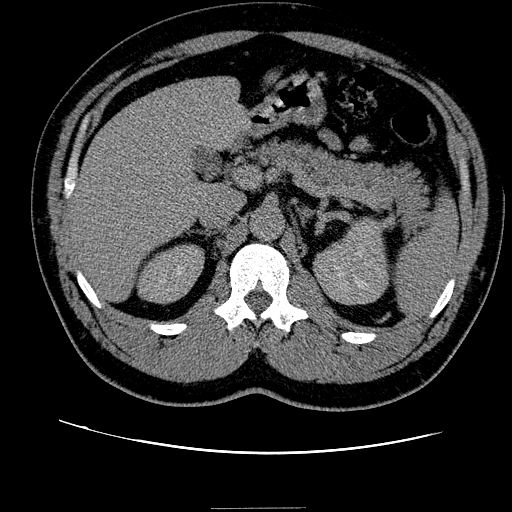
Picture 1: Contrast-enhanced CT (delayed phase), axial slice, soft-tissue window (W 300, L 70), mean of 5 thin slices.
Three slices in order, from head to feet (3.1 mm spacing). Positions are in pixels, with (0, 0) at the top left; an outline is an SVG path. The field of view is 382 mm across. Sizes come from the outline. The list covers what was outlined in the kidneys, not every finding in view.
FINDINGS:
1. Right kidney: 58 × 38 mm; outline M183 244L196 245L203 251L204 260L201 272L184 297L174 302L161 304L145 300L139 295L138 283L141 273L157 254Z.
2. The left kidney is seen (69 × 58 mm); outline M370 217L379 222L382 229L388 283L380 298L371 303L341 304L324 293L313 270V262L317 253L342 238L355 220Z.
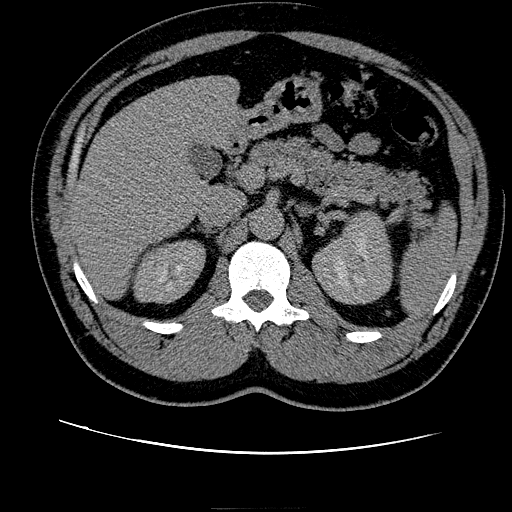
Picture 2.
FINDINGS:
1. The right kidney is seen (65 × 42 mm); outline M193 239L203 244L205 250L203 267L184 295L165 304L141 302L135 298L133 290L135 273L146 252L166 242Z.
2. The picture shows the left kidney, 74 × 62 mm; outline M372 209L383 220L391 245V284L384 296L371 303L344 304L323 290L312 268V259L320 247L341 232L348 215L359 210Z.
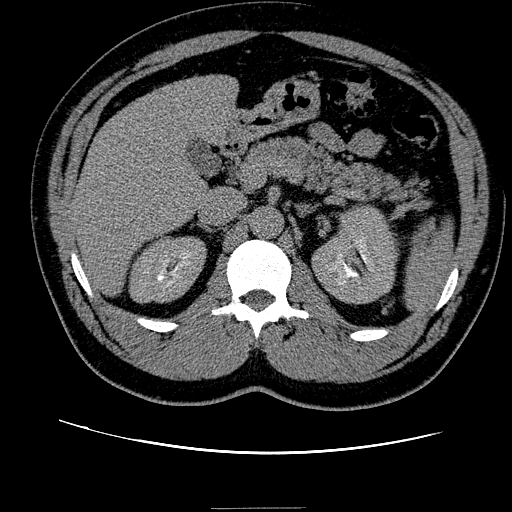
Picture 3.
FINDINGS:
1. The picture shows the right kidney, 68 × 45 mm; outline M194 236L204 242L206 255L202 269L183 296L165 303H139L131 298L129 285L133 264L150 244L165 237Z.
2. The picture shows the left kidney, 77 × 64 mm; outline M370 204L384 215L397 242L399 253L391 290L377 300L365 304H349L325 291L313 270L311 259L315 249L337 231L341 212L352 205Z.
3. The outer part of the tumor in the left kidney is seen (17 × 12 mm); outline M421 228L430 229L431 233L425 244L419 246L411 241V237L414 232Z.